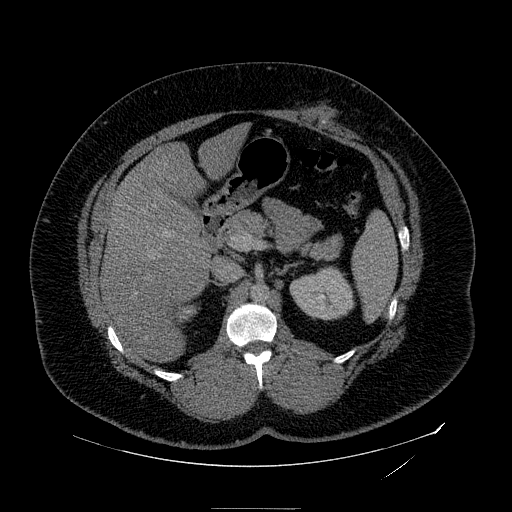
Picture 1: Contrast-enhanced CT, axial slice, soft-tissue window (W 400, L 90).
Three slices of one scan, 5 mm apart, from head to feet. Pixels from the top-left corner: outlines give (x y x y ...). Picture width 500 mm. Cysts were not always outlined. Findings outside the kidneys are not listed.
[{"finding": "right kidney", "details": "2.3 × 1.5 cm, mean 65 HU", "outline": "(190 304 195 305 197 308 196 313 190 319 181 322 176 317 176 314 179 307)"}, {"finding": "left kidney", "details": "6.7 × 5.6 cm, averaging 110 HU", "outline": "(323 267 336 267 352 289 354 306 345 316 336 319 313 319 293 300 290 284 293 280 315 274)"}]
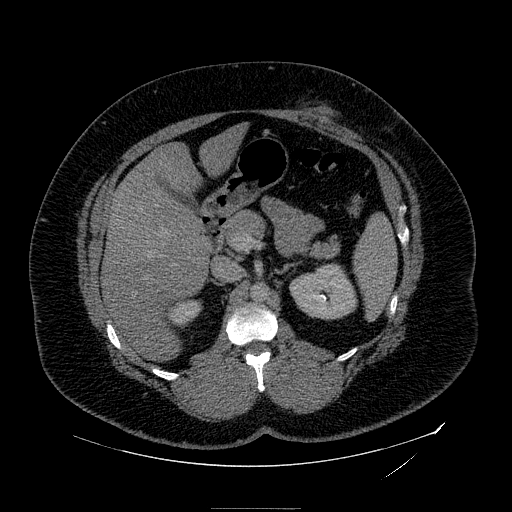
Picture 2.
[{"finding": "right kidney", "details": "3.7 × 2.5 cm, about 100 HU", "outline": "(188 299 201 300 202 309 198 316 186 326 175 326 168 319 168 310 175 303)"}, {"finding": "left kidney", "details": "7.0 × 5.7 cm, about 115 HU", "outline": "(323 264 340 264 355 290 357 306 353 312 337 319 320 319 308 316 297 307 290 294 290 282 301 274 313 271)"}]
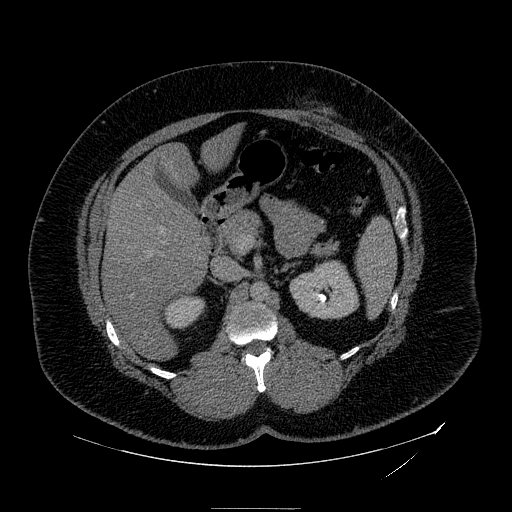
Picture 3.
[{"finding": "right kidney", "details": "4.5 × 3.0 cm, about 110 HU", "outline": "(184 295 193 295 203 298 205 303 203 312 189 326 182 329 171 328 165 322 164 307 172 300)"}, {"finding": "left kidney", "details": "7.2 × 6.1 cm, about 120 HU", "outline": "(327 260 339 260 345 265 355 286 359 306 338 319 311 317 297 306 290 292 290 281 312 270 317 264)"}]